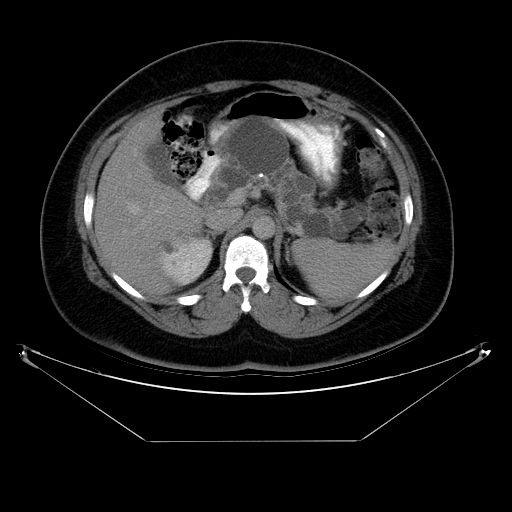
Picture 1: Axial slice of a contrast-enhanced CT, soft-tissue window (W 400, L 90).
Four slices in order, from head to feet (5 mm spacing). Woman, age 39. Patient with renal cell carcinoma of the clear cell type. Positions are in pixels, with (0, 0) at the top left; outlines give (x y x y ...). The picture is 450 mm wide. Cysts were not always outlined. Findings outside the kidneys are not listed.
- Right kidney: 54 × 43 mm, averaging 135 HU; outline (172 238 206 239 211 243 212 255 206 269 194 282 178 286 156 270 155 260 160 248)
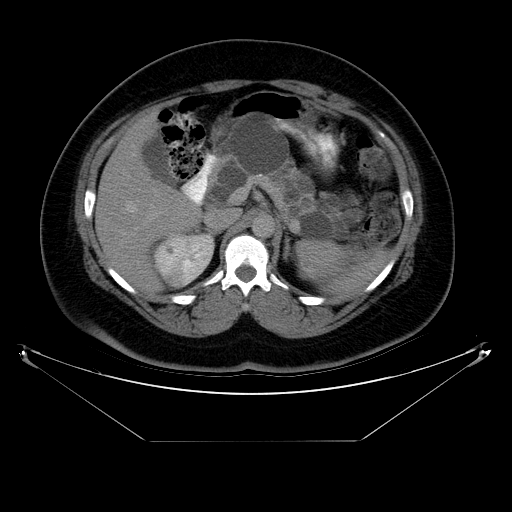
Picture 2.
- Right kidney: 60 × 46 mm, mean 145 HU; outline (170 233 210 234 215 245 209 264 200 276 183 288 173 288 163 282 153 266 155 246)
- Left kidney: 26 mm in long axis, mean 75 HU; outline (308 257 315 261 322 272 322 276 317 281 311 282 299 277 297 265 299 258)
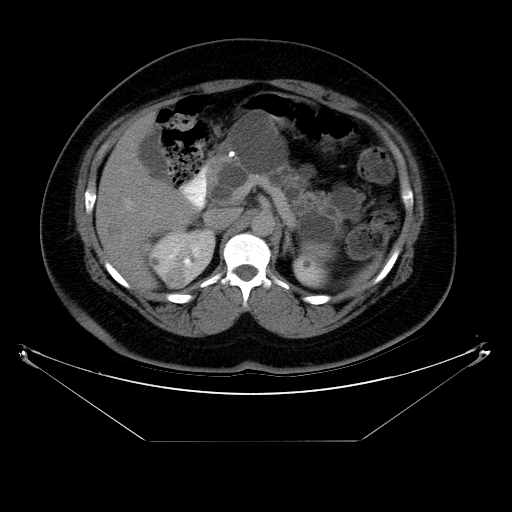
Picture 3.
- Right kidney: 67 × 52 mm, about 140 HU; outline (206 228 213 230 216 242 210 263 183 288 167 288 143 255 144 243 155 242 170 230)
- Left kidney: 37 mm in long axis; outline (298 254 310 254 328 266 329 272 328 281 323 288 308 287 302 284 294 275 292 265 294 258)
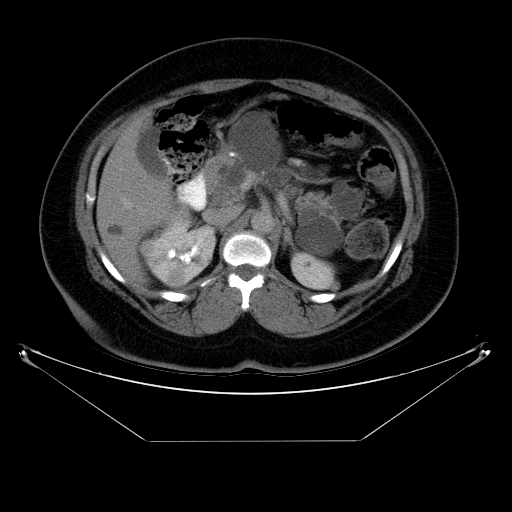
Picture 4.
- Right kidney: 70 mm in long axis, mean 140 HU; outline (183 210 198 224 212 226 217 240 211 262 200 274 182 286 169 287 151 273 139 248 144 239 165 225 166 219 172 213)
- Left kidney: 48 mm in long axis, about 135 HU; outline (302 251 318 259 327 260 334 265 337 282 334 288 314 289 300 284 291 270 290 261 292 254)